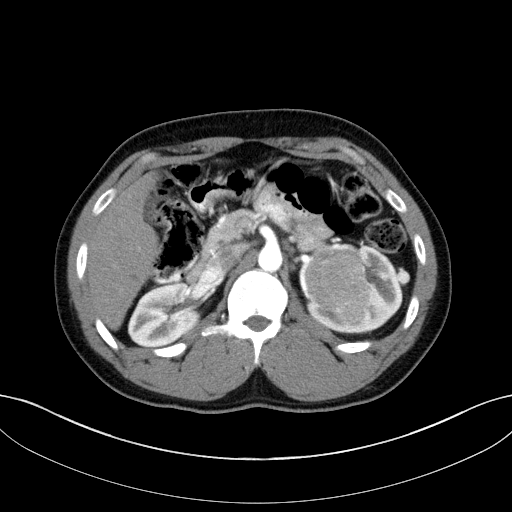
Picture 1: Contrast-enhanced CT (arterial phase), axial slice, soft-tissue window (W 350, L 50).
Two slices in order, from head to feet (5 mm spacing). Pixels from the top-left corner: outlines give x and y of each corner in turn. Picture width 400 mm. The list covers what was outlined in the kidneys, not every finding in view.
FINDINGS:
1. The right kidney is seen (61 mm in long axis); <outline>177 283 187 284 200 315 198 322 171 343 149 347 134 343 128 332 128 324 141 296 160 286</outline>.
2. A left renal mass is seen (64 mm in long axis, about 90 HU); <outline>326 247 350 248 360 256 370 297 363 316 351 323 325 312 306 295 302 273 315 252</outline>.
3. The left kidney is seen; <outline>347 246 372 247 385 254 396 269 402 298 396 313 381 326 360 333 339 332 316 320 307 309 307 300 301 285 301 274 304 292 309 299 325 312 350 324 355 323 363 317 371 296 360 256 355 249</outline>.
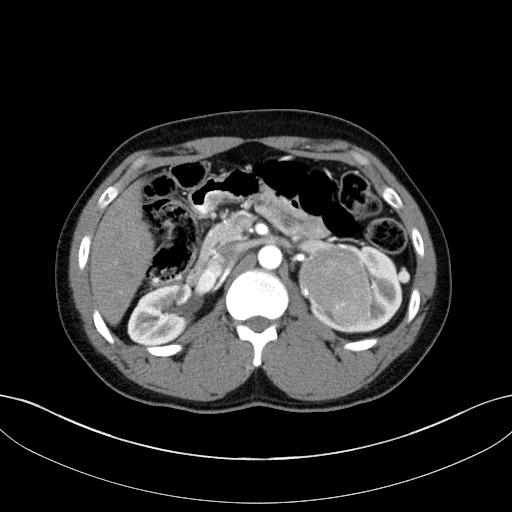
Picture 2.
FINDINGS:
1. Right kidney: 62 × 42 mm; <outline>185 284 189 286 191 317 177 338 153 345 133 341 128 333 128 322 133 309 144 294 165 286</outline>.
2. The picture shows a left renal mass, 66 mm in long axis, averaging 90 HU; <outline>326 245 337 245 350 249 358 254 368 279 370 302 367 316 357 323 342 323 308 299 301 288 301 264 310 255</outline>.
3. Left kidney: <outline>346 246 359 249 370 246 386 254 396 267 402 294 400 305 389 322 371 331 336 330 319 321 310 309 310 300 336 321 349 325 359 323 367 316 371 302 369 279 358 254</outline>.
IMPRESSION: Pathology of the left renal mass: chromophobe RCC.